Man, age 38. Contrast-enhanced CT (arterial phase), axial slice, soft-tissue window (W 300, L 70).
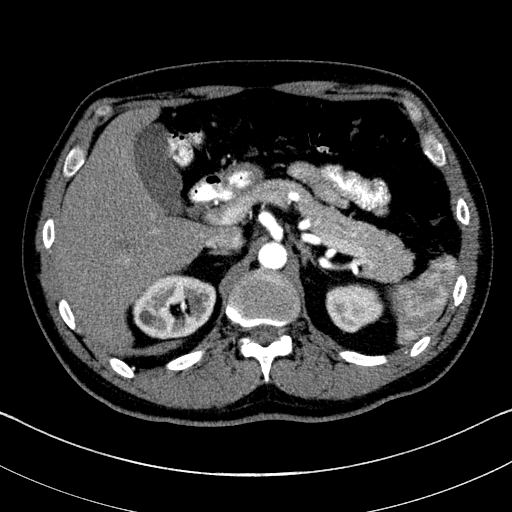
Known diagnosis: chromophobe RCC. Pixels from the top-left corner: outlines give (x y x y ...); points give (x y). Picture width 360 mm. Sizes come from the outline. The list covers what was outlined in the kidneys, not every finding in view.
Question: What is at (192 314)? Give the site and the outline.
Answer: Right kidney, 6.1 × 4.5 cm; outline (167 275 180 275 212 285 215 299 208 320 192 334 180 337 160 338 143 332 133 320 132 307 146 287 157 279).
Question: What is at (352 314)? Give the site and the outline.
Answer: Left kidney, 4.2 × 3.4 cm, about 135 HU; outline (348 285 372 288 378 292 383 305 382 314 378 319 354 332 344 331 328 314 326 294 328 290).